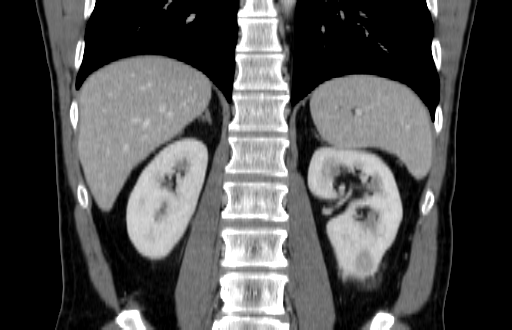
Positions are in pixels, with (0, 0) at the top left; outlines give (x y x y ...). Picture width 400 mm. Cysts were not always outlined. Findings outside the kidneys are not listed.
- Right kidney: 10.2 × 5.2 cm; outline (180 138 196 138 206 147 207 161 195 210 179 242 161 259 145 258 133 246 127 230 126 209 129 195 142 169 158 151)
- Left kidney: 10.2 cm in long axis; outline (336 147 342 151 371 151 391 170 401 199 402 217 394 242 381 261 362 249 346 265 338 267 325 226 329 218 344 210 348 203 327 201 316 197 310 191 307 181 308 167 317 148)
- Outer part of the mass in the left kidney: 3.2 × 2.2 cm; outline (362 250 366 250 377 260 378 267 377 271 371 277 364 281 345 281 339 274 340 266 346 265 353 259 356 253)
Contrast-enhanced CT, coronal reformat, soft-tissue window.